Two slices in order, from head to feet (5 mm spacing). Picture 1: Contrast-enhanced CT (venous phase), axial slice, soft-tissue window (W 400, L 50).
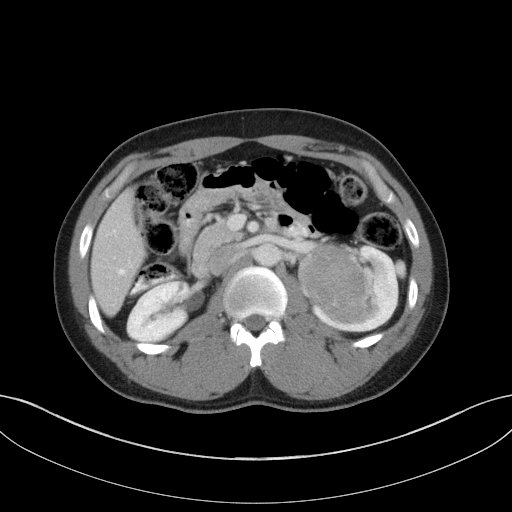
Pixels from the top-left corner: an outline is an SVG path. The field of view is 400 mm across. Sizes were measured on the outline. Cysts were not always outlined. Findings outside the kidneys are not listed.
FINDINGS:
1. The picture shows the right kidney, 6.2 cm in long axis; outline M170 281H184L188 284L190 293L183 304L187 318L171 336L155 342L136 340L128 336L126 328L128 317L140 296L158 284Z.
2. The picture shows a left renal mass, 6.5 cm in long axis, averaging 85 HU; outline M333 243L347 246L365 276V307L363 313L352 321L325 313L311 302L301 289L299 263L318 245Z.
3. The picture shows the left kidney, outline M348 246H371L386 252L394 262L398 298L392 317L376 328L360 332L340 330L322 322L312 312L311 303L326 313L347 322L357 319L363 313L367 303V279Z.
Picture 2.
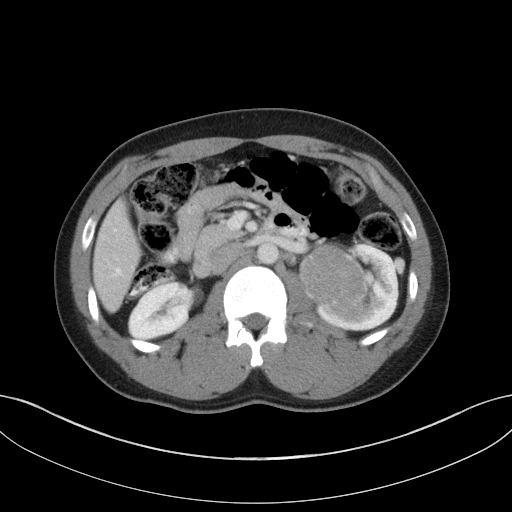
FINDINGS:
1. The right kidney is seen (5.9 × 3.8 cm, averaging 170 HU); outline M177 281L192 291V304L187 320L178 328L152 339L135 337L129 333L128 323L137 301L150 289Z.
2. A left renal mass is seen (6.1 × 4.7 cm, about 85 HU); outline M326 243L336 244L348 252L363 272L366 292L362 306L357 313L350 316L337 315L310 299L300 277L302 257Z.
3. The left kidney is seen; outline M363 243L386 252L393 258L398 297L396 308L387 321L367 330H349L326 322L318 314L316 303L340 317H350L361 309L367 292L364 272L345 249Z.
IMPRESSION: The left renal mass proved to be chromophobe RCC.